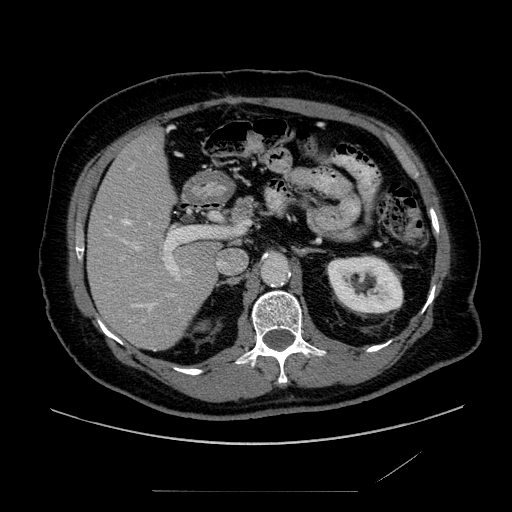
Contrast-enhanced CT, axial slice, soft-tissue window.
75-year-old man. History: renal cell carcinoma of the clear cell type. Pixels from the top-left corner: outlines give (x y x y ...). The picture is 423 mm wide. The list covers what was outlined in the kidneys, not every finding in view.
Right kidney: 14 × 8 mm; outline (203 320 208 320 208 329 194 329 194 326). The left kidney is seen (70 mm in long axis); outline (374 256 388 262 397 275 403 291 401 306 398 309 380 313 351 310 340 302 330 285 327 268 330 261 341 258).